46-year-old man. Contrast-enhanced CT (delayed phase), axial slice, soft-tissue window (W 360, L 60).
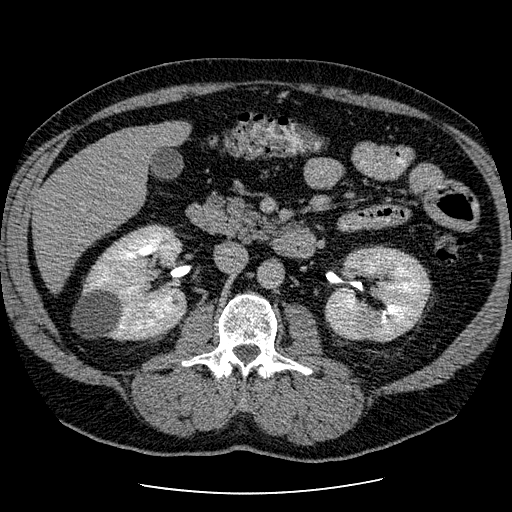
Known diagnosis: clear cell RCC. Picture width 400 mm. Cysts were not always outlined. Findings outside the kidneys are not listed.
Right renal cyst: 4.4 × 3.8 cm. The picture shows the right kidney, 9.8 × 8.1 cm. A tumor in the middle part of the left kidney is seen (2.1 cm in long axis). The picture shows the left kidney, 8.8 cm in long axis.